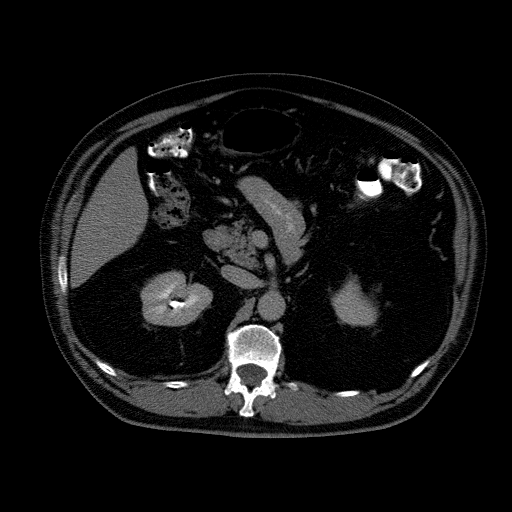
Picture 1: Contrast-enhanced CT (delayed phase), axial slice, soft-tissue window (W 450, L 110).
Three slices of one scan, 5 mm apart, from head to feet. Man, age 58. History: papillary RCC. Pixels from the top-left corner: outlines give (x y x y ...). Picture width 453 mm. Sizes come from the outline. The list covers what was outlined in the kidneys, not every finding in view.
| Finding | Details | Position |
|---|---|---|
| Right kidney | 66 × 50 mm, about 110 HU | outline (171 270 182 272 187 283 199 283 212 292 209 306 187 324 171 326 148 323 142 314 140 294 142 288 154 276) |
| Left kidney | 47 × 34 mm, mean 80 HU | outline (351 276 356 276 361 291 377 308 377 317 373 324 353 325 342 322 331 304 332 295 341 288) |
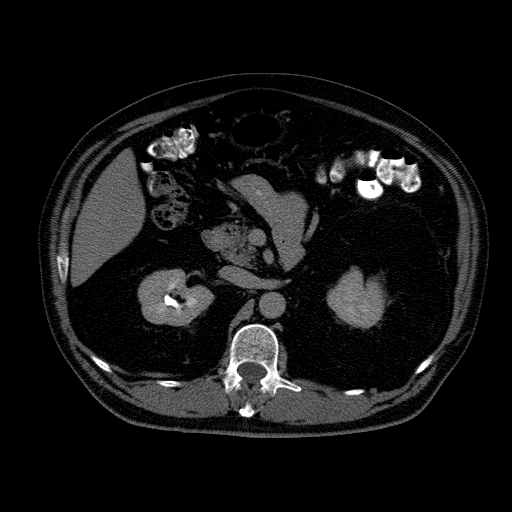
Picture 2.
| Finding | Details | Position |
|---|---|---|
| Right kidney | 68 × 50 mm, averaging 110 HU | outline (179 269 187 276 187 286 200 285 213 294 208 308 188 324 155 324 145 319 137 291 143 278 153 272) |
| Left kidney | 56 × 51 mm, about 90 HU | outline (353 267 360 270 364 282 376 277 386 294 381 318 367 328 352 326 337 318 326 300 329 289) |
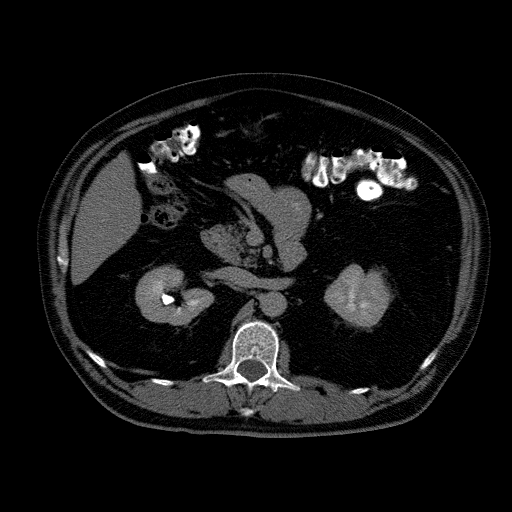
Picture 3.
| Finding | Details | Position |
|---|---|---|
| Right kidney | 70 × 52 mm, averaging 105 HU | outline (173 264 183 273 185 289 207 290 212 293 213 302 187 324 154 322 142 316 135 299 137 283 142 275 159 266) |
| Left kidney | 60 mm in long axis, averaging 95 HU | outline (350 264 358 264 364 273 372 269 380 270 391 293 391 300 377 324 370 327 348 324 324 299 327 287) |